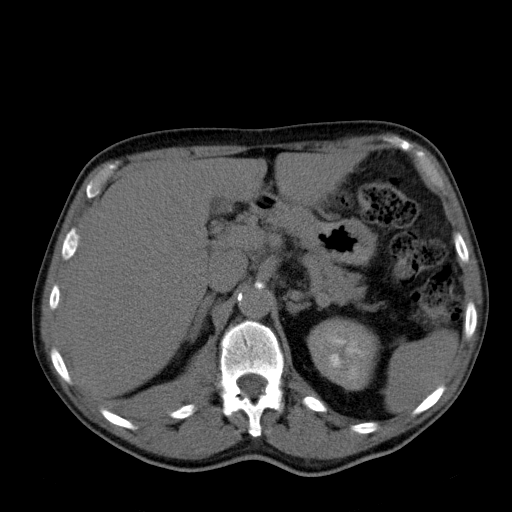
Axial slice of a delayed-phase CT, soft-tissue window (W 400, L 90).
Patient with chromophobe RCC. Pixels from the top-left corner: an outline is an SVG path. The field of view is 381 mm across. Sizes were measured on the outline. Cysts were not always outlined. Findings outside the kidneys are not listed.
- Left kidney: 60 × 50 mm; outline M334 316L350 318L367 327L377 337L379 343L372 378L365 388L348 391L320 374L314 366L306 338L310 329L323 320Z